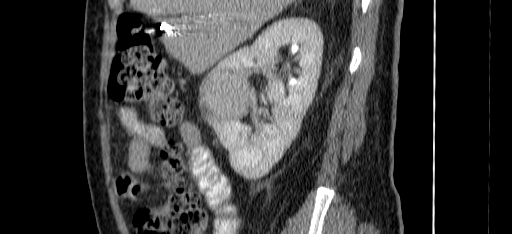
Sagittal reformat of a contrast-enhanced CT, soft-tissue window (W 360, L 60).
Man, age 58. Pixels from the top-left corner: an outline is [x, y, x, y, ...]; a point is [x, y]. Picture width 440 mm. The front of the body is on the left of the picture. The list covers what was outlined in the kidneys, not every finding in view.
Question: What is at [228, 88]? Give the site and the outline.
Answer: Mass in the right kidney, 5.5 cm in long axis, averaging 95 HU; outline [216, 66, 243, 70, 250, 84, 251, 104, 239, 118, 212, 126, 204, 119, 199, 107, 199, 88, 203, 77].
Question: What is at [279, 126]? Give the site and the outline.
Answer: Right kidney; outline [285, 17, 307, 17, 318, 23, 324, 40, 315, 95, 296, 137, 267, 174, 257, 179, 247, 179, 231, 167, 228, 152, 219, 142, 214, 129, 221, 122, 242, 116, 252, 104, 251, 84, 243, 70, 217, 65, 240, 47, 251, 44, 274, 21].